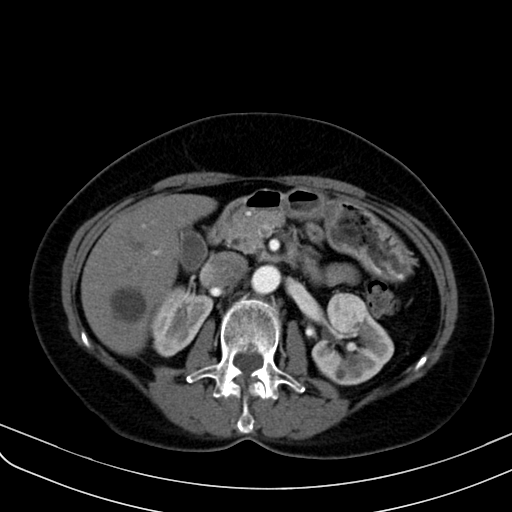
Axial slice of an arterial-phase CT, soft-tissue window (W 450, L 110).
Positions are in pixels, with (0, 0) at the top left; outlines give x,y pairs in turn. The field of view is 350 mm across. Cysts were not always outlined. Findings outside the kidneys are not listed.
A right renal cyst is seen (2.5 × 2.1 cm, averaging 5 HU); outline (130,288,131,289,137,291,142,296,144,301,145,307,144,313,137,319,132,320,127,320,118,317,114,311,112,304,112,297,116,292,121,290,128,290). Right kidney: 5.3 × 3.2 cm, averaging 130 HU; outline (177,286,210,296,213,302,211,311,188,346,171,356,161,356,152,346,150,325,163,299). Mass in the middle part of the left kidney: 3.2 cm in long axis, about 175 HU; outline (338,292,357,295,362,299,368,312,365,324,357,334,349,337,336,334,331,328,327,317,329,299,332,294). The picture shows the left kidney, outline (369,314,390,337,394,349,391,358,368,380,349,385,333,382,320,373,312,356,312,350,320,337,321,332,328,324,336,334,344,338,357,334,365,325).
The mass in the middle part of the left kidney proved to be clear cell renal cell carcinoma.